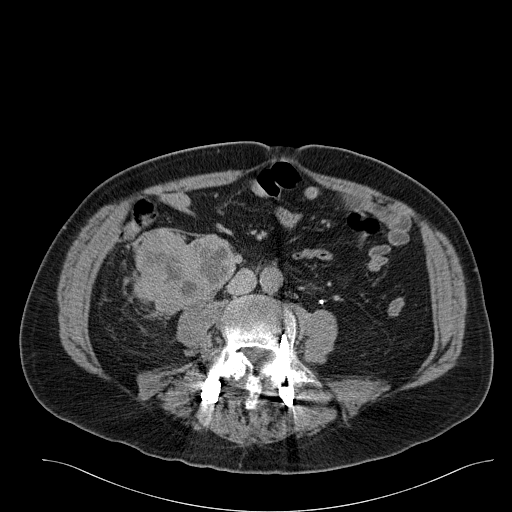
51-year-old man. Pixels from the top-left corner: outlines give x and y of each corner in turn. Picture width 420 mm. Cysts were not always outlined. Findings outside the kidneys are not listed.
FINDINGS: The picture shows a right renal mass, 92 mm in long axis, mean 65 HU; <outline>162 228 170 229 180 234 188 244 202 235 215 234 227 240 238 255 239 261 228 281 203 306 180 309 174 314 163 314 155 310 153 302 144 303 134 293 134 283 140 274 135 263 135 250 143 239 144 233</outline>.
IMPRESSION: The right renal mass proved to be renal cell carcinoma of the clear cell type.
Contrast-enhanced CT (delayed phase), axial slice, soft-tissue window (W 400, L 50).